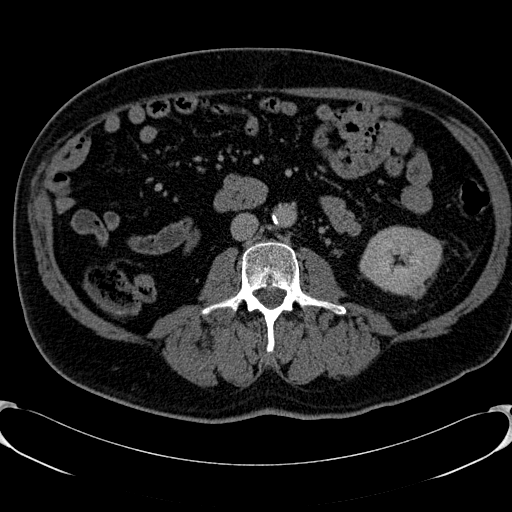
Picture 1: Contrast-enhanced CT (venous phase), axial slice, soft-tissue window.
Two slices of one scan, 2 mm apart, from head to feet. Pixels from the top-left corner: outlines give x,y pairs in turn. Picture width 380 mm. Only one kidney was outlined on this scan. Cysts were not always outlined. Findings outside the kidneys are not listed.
[{"finding": "left kidney", "details": "6.4 cm in long axis", "outline": "(390,226,418,228,437,238,442,246,442,259,435,275,425,280,424,285,412,282,407,288,409,295,385,291,360,271,360,261,369,239,378,231)"}, {"finding": "left renal mass", "details": "1.3 × 1.3 cm", "outline": "(412,282,419,282,424,286,425,289,423,294,418,298,410,296,408,293,408,288)"}]
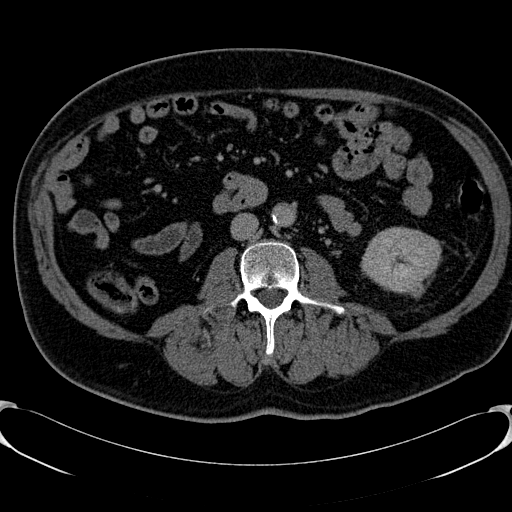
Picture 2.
[{"finding": "left kidney", "details": "6.2 × 5.1 cm", "outline": "(390,227,417,229,437,239,441,247,441,259,435,272,422,284,411,285,408,293,387,290,362,271,362,258,370,240,378,232)"}, {"finding": "left renal mass", "details": "1.2 × 1.1 cm", "outline": "(418,283,422,284,424,290,418,297,414,297,409,294,409,289,411,285)"}]